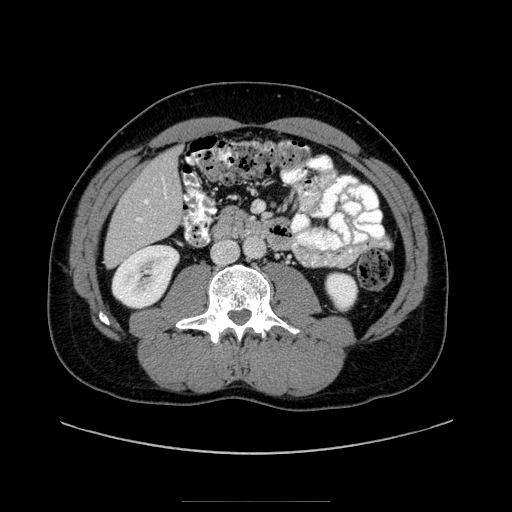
Picture 1: Contrast-enhanced CT, axial slice, soft-tissue window (W 360, L 60).
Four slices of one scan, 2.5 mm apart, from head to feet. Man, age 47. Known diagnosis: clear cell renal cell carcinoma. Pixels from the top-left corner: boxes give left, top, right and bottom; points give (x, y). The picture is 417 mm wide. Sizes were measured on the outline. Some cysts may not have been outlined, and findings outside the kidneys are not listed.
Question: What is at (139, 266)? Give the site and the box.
Answer: Right kidney, 6.4 × 4.3 cm, averaging 165 HU; <box>111 245 179 308</box>.
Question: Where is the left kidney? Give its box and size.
Answer: <box>324 272 357 311</box>, 3.4 cm in long axis, about 165 HU.
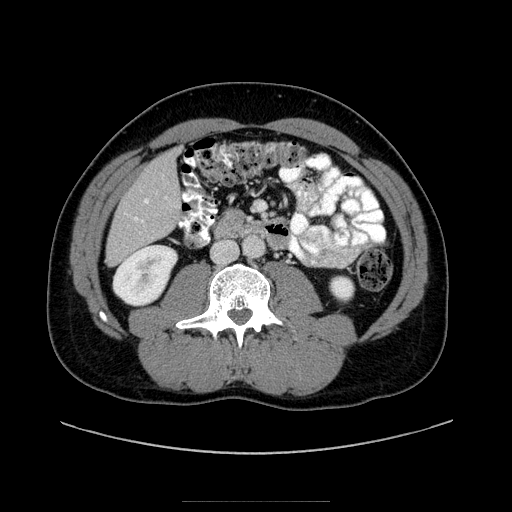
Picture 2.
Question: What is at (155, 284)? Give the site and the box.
Answer: Right kidney, 6.2 cm in long axis, averaging 170 HU; <box>112 244 178 306</box>.
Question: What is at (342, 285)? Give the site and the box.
Answer: Left kidney, 2.5 × 2.1 cm; <box>329 275 354 303</box>.
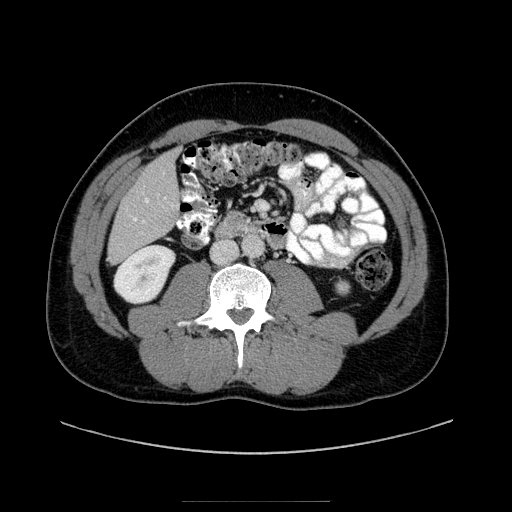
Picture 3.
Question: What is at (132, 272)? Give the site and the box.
Answer: Right kidney, 5.8 × 4.0 cm, about 175 HU; <box>113 245 175 303</box>.
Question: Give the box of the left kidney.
Answer: <box>334 280 350 295</box>, 1.4 × 1.3 cm, about 85 HU.
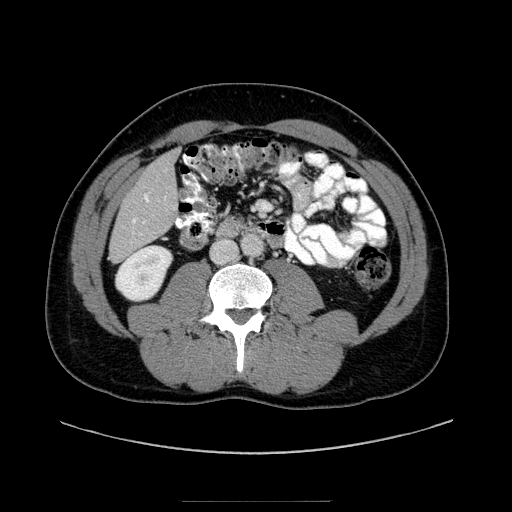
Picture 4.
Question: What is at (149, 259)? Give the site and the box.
Answer: Right kidney, 5.4 × 3.8 cm, averaging 175 HU; <box>114 245 172 301</box>.